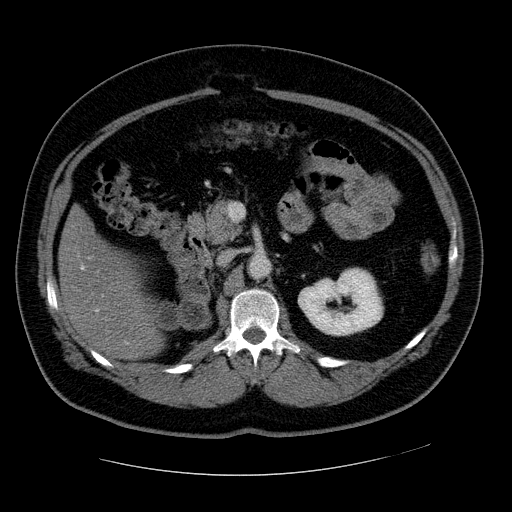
Picture 1: Contrast-enhanced CT, axial slice, soft-tissue window.
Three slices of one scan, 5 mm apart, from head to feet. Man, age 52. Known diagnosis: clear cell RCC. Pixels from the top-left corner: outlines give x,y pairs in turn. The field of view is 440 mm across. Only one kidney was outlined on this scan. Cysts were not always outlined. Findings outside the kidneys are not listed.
The picture shows the left kidney, 76 × 62 mm; outline (354,266,370,271,380,289,384,310,380,321,366,330,342,336,326,334,312,325,299,307,299,292,320,278,336,280,340,271).
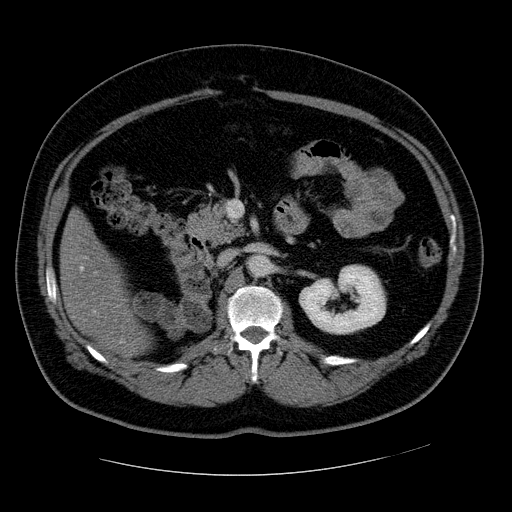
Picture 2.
Left kidney: 77 mm in long axis; outline (349,264,361,264,371,268,380,278,387,299,385,313,378,323,347,334,324,332,312,325,299,305,299,293,303,287,311,284,317,278,331,278,336,282,340,268).
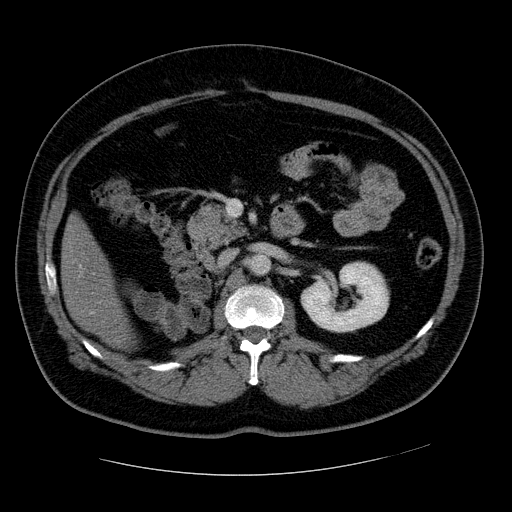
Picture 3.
The picture shows the left kidney, 78 × 59 mm; outline (364,261,373,264,385,278,389,290,387,310,383,318,352,332,330,332,312,322,300,303,300,294,318,276,330,272,337,279,341,267,350,262).